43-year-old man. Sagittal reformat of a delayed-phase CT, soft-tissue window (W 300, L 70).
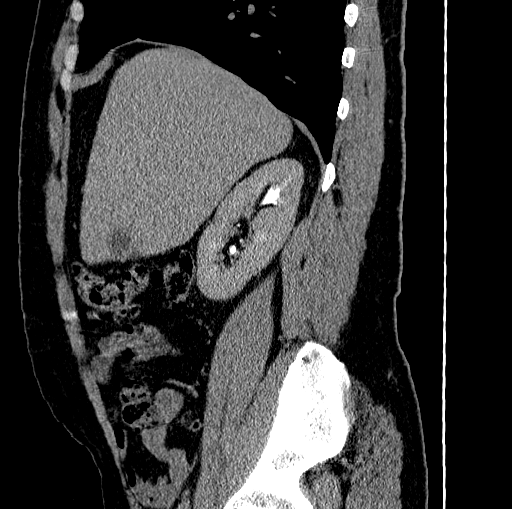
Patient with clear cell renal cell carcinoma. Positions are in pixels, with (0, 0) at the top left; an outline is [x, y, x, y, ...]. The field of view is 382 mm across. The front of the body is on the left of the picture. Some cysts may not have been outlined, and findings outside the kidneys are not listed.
- Right kidney: mean 90 HU; outline [281, 158, 290, 158, 300, 162, 304, 176, 293, 228, 281, 248, 234, 297, 225, 300, 213, 300, 206, 297, 197, 283, 197, 247, 203, 230, 213, 219, 220, 203, 237, 183, 265, 163]